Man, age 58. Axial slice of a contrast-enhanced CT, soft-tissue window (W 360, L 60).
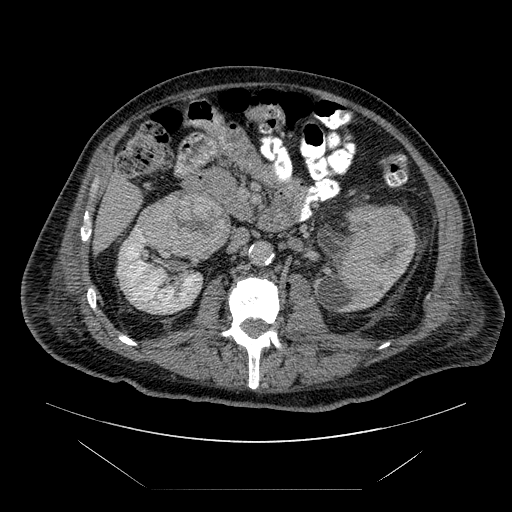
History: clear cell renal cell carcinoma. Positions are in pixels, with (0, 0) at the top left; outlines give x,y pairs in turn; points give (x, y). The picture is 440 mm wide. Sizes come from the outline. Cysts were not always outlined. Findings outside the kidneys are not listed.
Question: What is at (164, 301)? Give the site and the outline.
Answer: Right kidney, 85 × 68 mm; outline (136,223,146,243,155,250,166,252,182,262,198,263,193,268,202,274,202,288,188,307,171,314,153,314,130,304,120,291,115,275,120,244).
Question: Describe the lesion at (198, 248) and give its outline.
Answer: Right renal mass, 81 mm in long axis, about 85 HU; outline (182,190,198,192,212,197,222,206,229,216,229,236,226,243,209,257,195,263,149,246,137,221,141,210,172,192).
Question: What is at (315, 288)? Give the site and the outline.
Answer: Left kidney (part 1 of 3); outline (320,278,316,286,315,293,314,291,313,285,315,280).
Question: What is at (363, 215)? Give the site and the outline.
Answer: Left kidney (part 2 of 3); outline (368,204,377,207,371,210,370,214,367,215,365,219,361,218,357,221,349,223,345,216,347,210,354,207).
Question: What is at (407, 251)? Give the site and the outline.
Answer: Left kidney (part 3 of 3), mean 90 HU; outline (411,223,414,231,414,252,406,271,374,305,356,311,339,312,351,302,355,292,375,287,381,290,393,282,399,248,404,232).
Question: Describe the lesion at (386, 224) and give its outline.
Answer: Left renal cyst or adjoining cysts, 109 mm in long axis; outline (389,204,400,207,410,221,398,248,393,282,380,289,375,286,357,290,347,305,338,311,328,311,317,299,316,291,320,278,336,272,330,254,335,243,349,233,349,224,366,219,375,208).